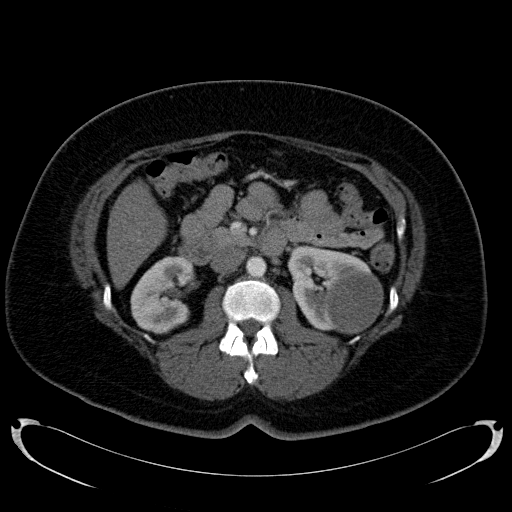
Contrast-enhanced CT, axial slice, soft-tissue window (W 450, L 110).
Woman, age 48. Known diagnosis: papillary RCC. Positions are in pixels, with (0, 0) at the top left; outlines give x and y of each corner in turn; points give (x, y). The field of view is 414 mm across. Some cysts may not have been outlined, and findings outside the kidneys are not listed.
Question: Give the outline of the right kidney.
Answer: <outline>169 256 182 257 192 263 195 275 194 287 181 299 189 310 187 320 165 333 154 333 138 326 132 315 130 302 135 285 153 263</outline>, 67 mm in long axis.
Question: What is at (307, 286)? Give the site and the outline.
Answer: Left kidney; <outline>299 246 348 253 367 263 371 271 347 271 330 283 322 304 334 329 322 330 311 325 294 297 288 260 292 250</outline>.
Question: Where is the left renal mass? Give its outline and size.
Answer: <outline>361 271 376 276 381 285 383 297 380 312 363 330 351 334 340 332 330 321 323 298 330 283 347 272</outline>, 54 mm in long axis.